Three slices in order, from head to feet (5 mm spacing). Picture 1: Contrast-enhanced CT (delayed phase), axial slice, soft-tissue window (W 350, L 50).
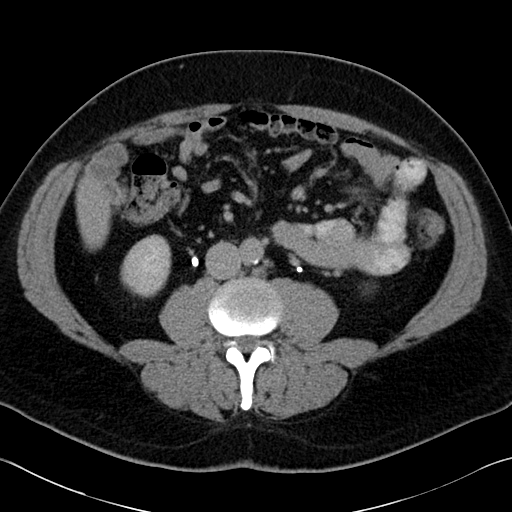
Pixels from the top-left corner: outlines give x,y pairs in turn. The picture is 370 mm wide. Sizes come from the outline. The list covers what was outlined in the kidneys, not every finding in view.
- Right kidney: 47 × 35 mm, mean 95 HU; outline (158,235,169,247,169,273,156,295,143,297,132,293,122,283,120,268,123,259,136,242)
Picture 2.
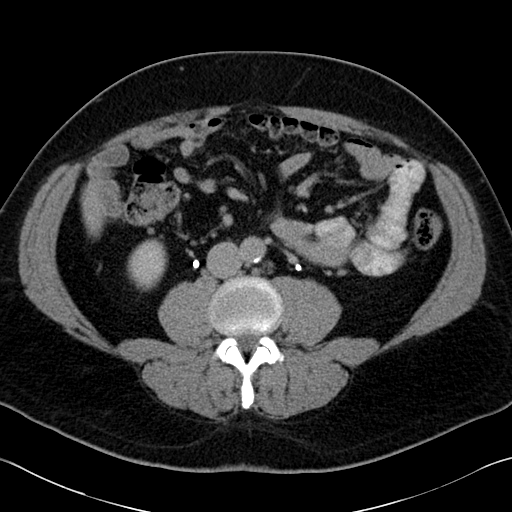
- Right kidney: 39 × 28 mm, mean 75 HU; outline (148,239,157,239,162,242,165,248,166,267,157,285,143,291,129,277,128,260,138,244)
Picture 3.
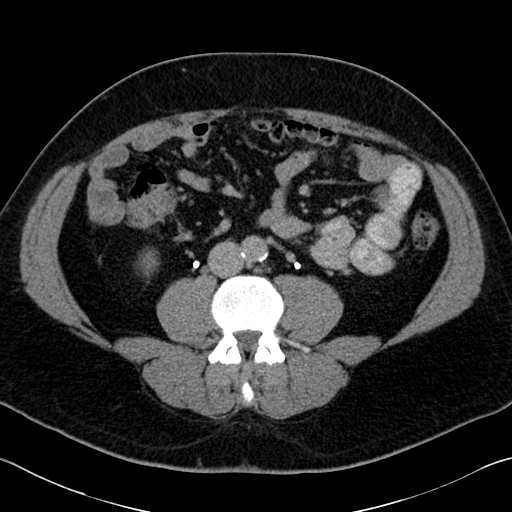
- Right kidney: 19 × 14 mm, about 15 HU; outline (148,250,152,250,155,252,158,264,147,275,144,273,140,265,140,258)